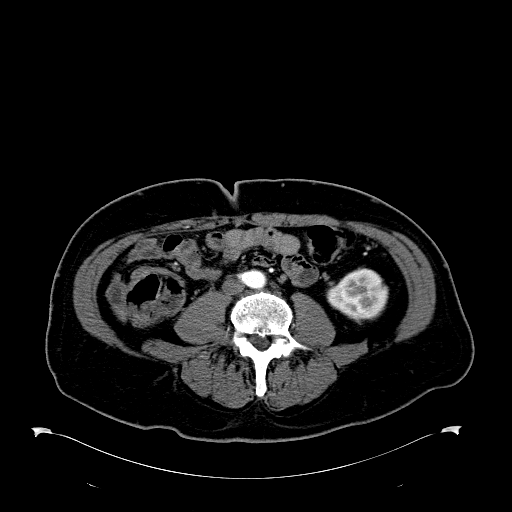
Axial slice of an arterial-phase CT, soft-tissue window.
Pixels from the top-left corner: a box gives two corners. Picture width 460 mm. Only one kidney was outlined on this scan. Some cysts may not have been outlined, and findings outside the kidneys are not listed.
- Left kidney: 5.7 × 4.8 cm; box x1=326 y1=268 x2=388 y2=322